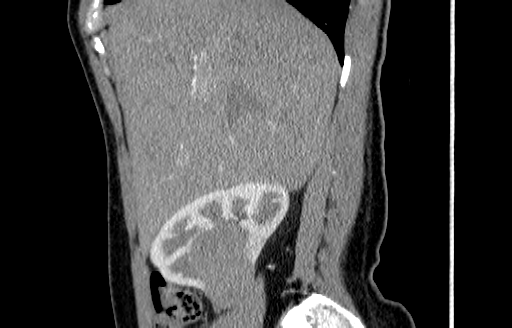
Arterial-phase CT, sagittal reformat, soft-tissue window (W 350, L 50).
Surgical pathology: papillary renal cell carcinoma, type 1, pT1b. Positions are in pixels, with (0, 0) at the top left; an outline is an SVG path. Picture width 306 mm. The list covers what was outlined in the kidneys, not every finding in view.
The right kidney is seen; outline M248 182L280 184L289 194L288 210L274 233L267 239L256 262H253L250 256L246 232L236 225H214L199 232L191 240L187 264L194 277L200 280L201 289L168 283L150 260V247L164 222L177 209L198 196Z. Mass in the lower pole of the right kidney: 51 × 42 mm; outline M215 226L241 228L247 236V249L255 264L254 279L247 294L229 308L213 306L202 291L200 280L194 276L188 264L192 240L199 232Z.